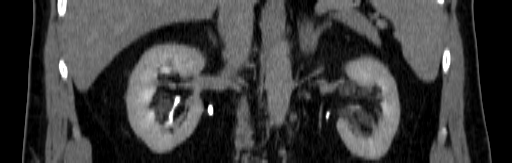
TECHNIQUE: Coronal reformat of a delayed-phase CT, soft-tissue window.
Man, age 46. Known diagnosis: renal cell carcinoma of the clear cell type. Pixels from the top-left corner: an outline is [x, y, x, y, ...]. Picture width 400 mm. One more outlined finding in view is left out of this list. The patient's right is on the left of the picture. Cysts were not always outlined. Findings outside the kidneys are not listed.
FINDINGS:
1. The right kidney is seen (88 × 62 mm); outline [175, 42, 200, 51, 204, 58, 201, 71, 203, 87, 200, 94, 204, 110, 190, 136, 169, 152, 153, 152, 136, 136, 130, 124, 125, 97, 129, 77, 141, 54, 154, 45].
2. Left kidney: 83 mm in long axis; outline [365, 54, 380, 61, 395, 80, 399, 102, 396, 133, 387, 152, 378, 159, 366, 159, 352, 155, 336, 127, 339, 111, 350, 105, 360, 106, 362, 111, 371, 115, 374, 120, 377, 120, 380, 110, 375, 97, 376, 90, 373, 90, 367, 95, 359, 95, 357, 86, 350, 95, 345, 95, 343, 91, 342, 81, 349, 78, 345, 71, 346, 64].